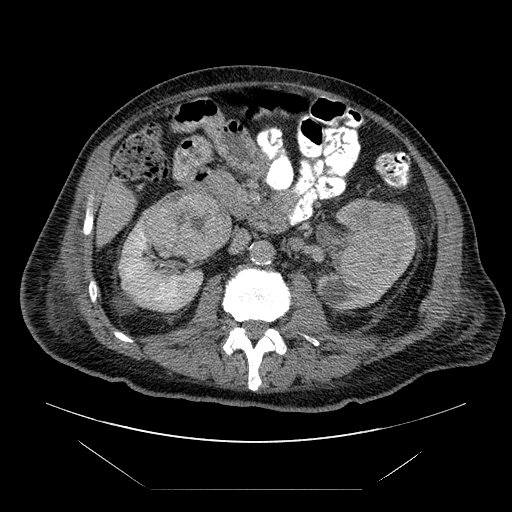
Picture 1: Axial slice of a contrast-enhanced CT, soft-tissue window.
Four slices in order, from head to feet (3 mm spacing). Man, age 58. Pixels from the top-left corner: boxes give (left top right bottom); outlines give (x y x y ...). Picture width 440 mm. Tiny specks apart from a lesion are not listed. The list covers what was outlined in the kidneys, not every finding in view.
Edge of the cyst in the right kidney: 24 mm in long axis; outline (118 292 126 292 133 299 136 305 136 311 120 315 112 305 112 299). The picture shows the right kidney, outline (140 218 143 235 155 250 174 256 170 258 182 263 202 262 198 267 202 271 202 284 194 299 176 311 162 312 142 308 120 287 117 265 127 234). A mass in the right kidney is seen (79 mm in long axis); outline (175 190 208 194 216 198 229 213 231 222 229 239 213 256 201 262 191 263 182 257 155 250 144 235 141 213). The picture shows the left kidney (part 1 of 4), outline (332 261 338 276 326 280 318 291 317 288 319 277 329 271 335 270 331 264). The picture shows the left kidney (part 2 of 4), outline (364 198 380 202 365 215 359 216 347 229 337 221 336 212 355 199). Left kidney (part 3 of 4): outline (386 291 378 300 366 306 351 309 333 307 346 301 350 292). Left kidney (part 4 of 4): outline (412 227 415 240 414 254 399 277 402 257). Cyst or adjoining cysts in the left kidney: 108 × 66 mm; outline (381 202 404 205 408 210 412 226 401 257 400 274 394 283 386 290 350 291 348 299 339 305 331 306 326 304 319 295 319 290 326 280 338 276 331 254 333 237 346 232 350 225 359 216 366 215).
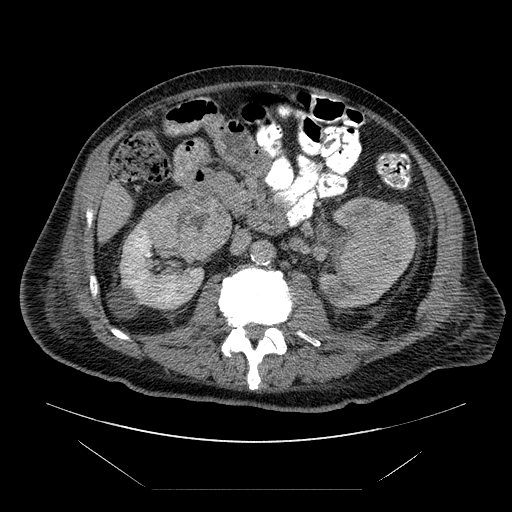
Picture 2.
A cyst in the right kidney is seen (31 × 26 mm); outline (119 285 123 287 131 288 133 289 137 298 139 306 139 309 135 316 130 318 119 318 114 315 108 306 107 302 110 297 108 296 108 293 111 291 114 287). The right kidney is seen; outline (142 217 148 236 156 249 167 251 176 257 171 258 182 263 205 261 202 284 187 303 174 310 164 311 140 305 133 289 120 284 118 267 122 244). A mass in the right kidney is seen (77 × 62 mm); outline (175 190 199 192 216 197 229 213 231 229 228 239 218 250 205 260 188 262 167 250 155 248 145 229 144 212). The picture shows the left kidney (part 1 of 4), outline (332 258 335 264 338 281 334 284 328 285 322 291 319 286 319 278 321 273 325 271 336 272 329 265). Left kidney (part 2 of 4): outline (364 196 381 201 371 212 360 216 348 229 344 229 333 219 334 210 356 197). The picture shows the left kidney (part 3 of 4), outline (347 288 362 294 382 293 375 301 365 305 340 307 333 305 345 298). Left kidney (part 4 of 4): outline (414 235 415 242 413 257 402 273 402 262 406 258 410 236). Cyst or adjoining cysts in the left kidney: 106 × 66 mm; outline (381 202 403 204 408 209 414 233 410 236 399 277 387 291 381 293 362 293 347 287 345 298 334 303 327 300 323 291 328 285 339 280 332 257 333 237 349 229 360 216 372 212).
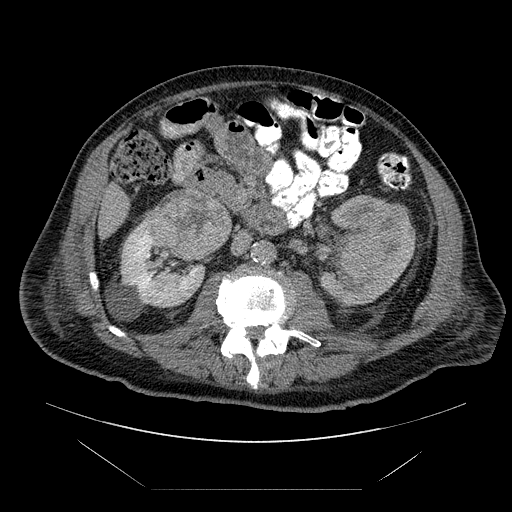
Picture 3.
A cyst in the right kidney is seen (39 × 31 mm); outline (111 281 117 284 121 283 135 285 137 287 143 305 139 315 131 321 116 320 107 308 105 292 107 285). The right kidney is seen; outline (145 217 155 245 170 251 175 259 195 263 196 260 205 259 202 283 192 297 180 305 161 308 144 305 136 285 123 283 120 280 122 244 130 230). A mass in the right kidney is seen (74 × 62 mm); outline (176 189 196 190 216 197 229 211 231 228 228 238 218 250 203 259 188 261 155 245 149 233 146 217 148 211). Left kidney (part 1 of 4): box (333 234 343 242). The left kidney (part 2 of 4) is seen; outline (334 255 339 277 346 286 360 294 380 295 366 304 342 305 321 286 320 277 322 271 330 270 328 263). The left kidney (part 3 of 4) is seen; outline (367 195 381 199 372 214 360 216 346 231 340 229 332 221 332 210 354 196). Left kidney (part 4 of 4): outline (414 238 413 256 403 270 404 265 409 260 410 247 412 240). A cyst in the left kidney is seen (86 mm in long axis); outline (382 200 401 203 408 209 408 218 414 229 408 260 401 274 388 291 379 295 360 293 346 286 337 269 336 241 350 229 360 216 372 214).
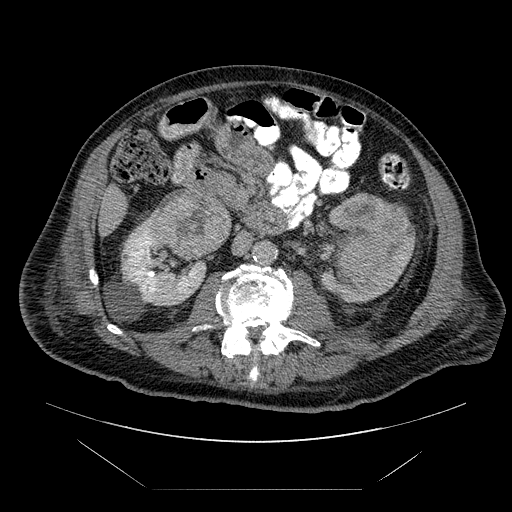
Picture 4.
A cyst in the right kidney is seen (42 mm in long axis); outline (113 279 117 282 130 281 139 285 141 298 145 304 144 311 139 318 130 322 125 320 119 322 111 318 107 311 104 300 104 285). The picture shows the right kidney, outline (148 216 156 243 166 247 168 253 171 251 178 257 174 257 205 259 206 271 202 284 177 305 146 304 139 285 121 278 120 253 129 232). A mass in the right kidney is seen (71 mm in long axis); outline (176 189 195 190 215 197 229 212 231 224 229 235 220 247 204 257 179 257 155 240 150 215 164 196). Left kidney (part 1 of 2): outline (358 193 365 193 382 199 380 204 370 213 359 216 353 228 338 241 334 255 338 275 346 284 362 293 376 297 366 302 347 303 327 291 321 282 321 274 328 264 329 259 333 257 333 235 345 231 333 226 329 221 329 214 347 198). The left kidney (part 2 of 2) is seen; box (409 245 414 260). A cyst in the left kidney is seen (84 × 62 mm); outline (383 200 406 208 409 219 414 225 414 243 408 262 393 287 378 296 372 296 360 292 340 278 335 256 338 241 353 228 359 216 373 211).